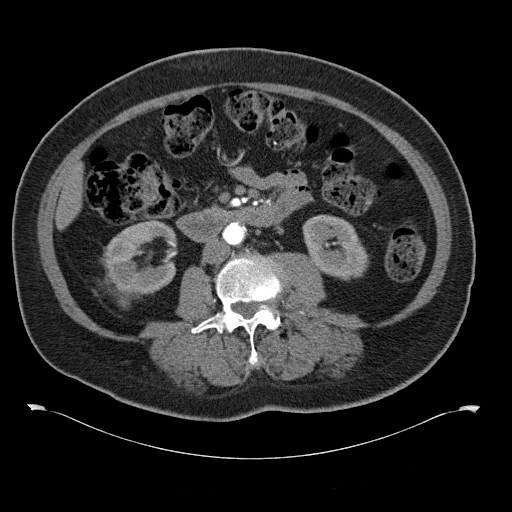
Picture 1: Axial slice of a contrast-enhanced CT, soft-tissue window.
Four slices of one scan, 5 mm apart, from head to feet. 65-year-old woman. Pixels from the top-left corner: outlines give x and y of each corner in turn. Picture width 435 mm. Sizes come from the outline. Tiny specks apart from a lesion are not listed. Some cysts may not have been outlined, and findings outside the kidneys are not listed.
The picture shows the outer part of the right renal mass, 19 × 14 mm; <outline>115 288 131 292 133 296 131 297 129 304 127 307 124 307 118 304 117 296 112 290</outline>. Right kidney: 70 mm in long axis; <outline>148 221 164 223 173 230 176 238 177 252 172 259 175 273 171 280 151 293 138 296 133 296 127 289 115 288 109 281 102 261 110 239 133 224</outline>. Left kidney: 66 × 47 mm; <outline>316 215 330 215 350 223 367 254 368 264 365 271 357 277 345 280 320 271 311 259 305 244 303 226 305 221</outline>.
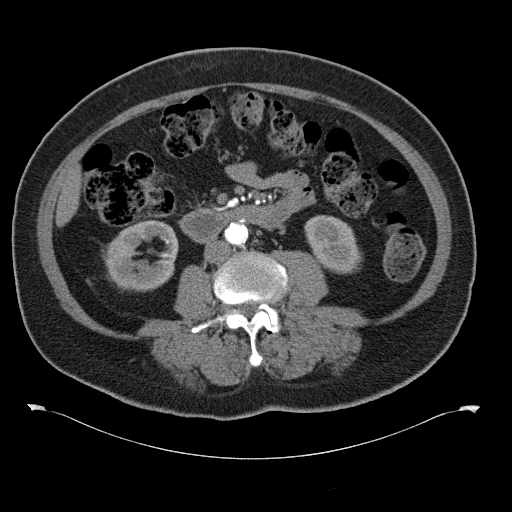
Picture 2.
The right kidney is seen (68 × 58 mm); <outline>154 220 169 225 176 236 177 251 174 269 169 278 154 289 137 290 119 287 110 278 104 259 110 242 121 230 135 223</outline>. The picture shows the left kidney, 60 × 40 mm; <outline>317 215 327 215 347 223 361 254 357 270 350 273 338 273 322 267 307 241 305 222</outline>.
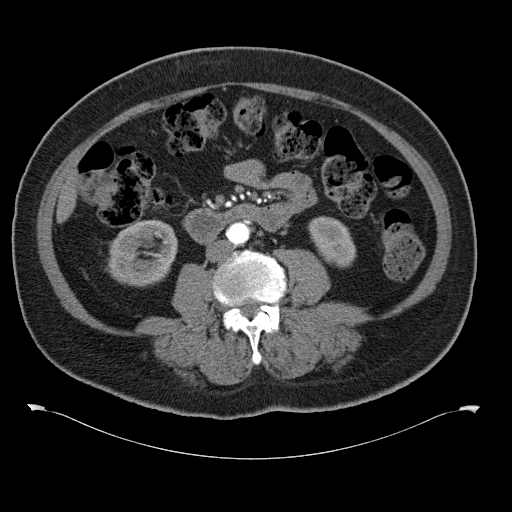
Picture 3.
The right kidney is seen (66 × 55 mm); <outline>157 220 169 224 176 237 176 254 169 272 161 281 136 286 118 282 110 275 108 266 110 244 120 230 132 223</outline>. The left kidney is seen (52 × 33 mm); <outline>331 217 349 229 356 255 350 266 338 267 322 258 307 228 313 218</outline>.
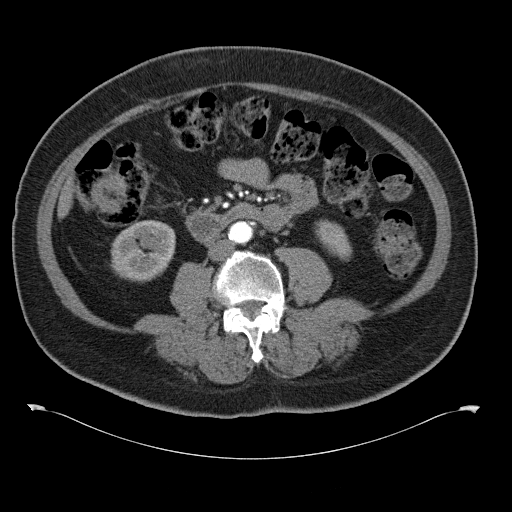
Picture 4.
Right kidney: 62 × 49 mm; <outline>145 220 167 224 174 231 175 247 167 267 161 274 142 282 121 277 111 267 110 251 121 230</outline>. The left kidney is seen (42 mm in long axis); <outline>320 220 327 220 342 226 351 248 349 259 340 259 328 252 315 233 315 223</outline>.